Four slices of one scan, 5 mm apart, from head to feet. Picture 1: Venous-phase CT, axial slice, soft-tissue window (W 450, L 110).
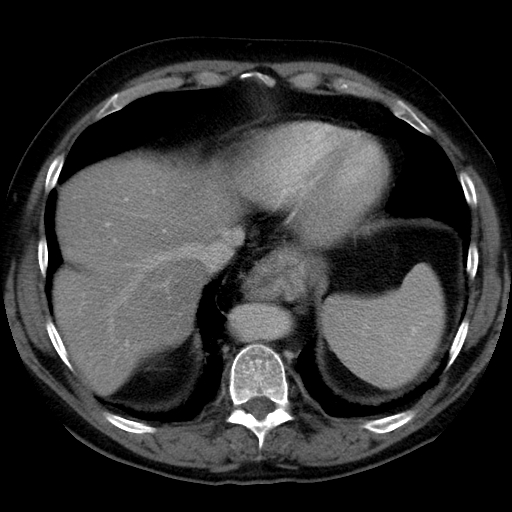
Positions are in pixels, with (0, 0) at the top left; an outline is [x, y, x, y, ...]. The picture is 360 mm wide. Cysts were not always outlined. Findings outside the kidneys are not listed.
Edge of the cyst in the right kidney: 1.2 × 0.8 cm; outline [152, 355, 158, 355, 159, 357, 153, 367, 150, 367, 148, 364, 144, 363, 144, 360, 146, 358].
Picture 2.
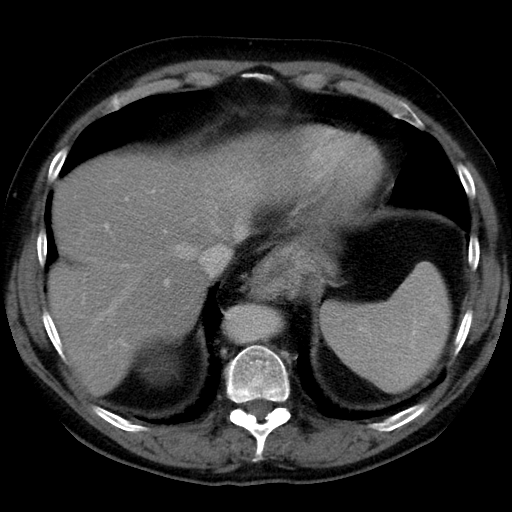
The outer part of the cyst in the right kidney is seen (3.5 cm in long axis); outline [155, 339, 163, 339, 173, 342, 173, 350, 177, 355, 179, 369, 177, 377, 173, 375, 170, 382, 161, 385, 152, 384, 146, 381, 140, 371, 134, 369, 132, 365, 134, 351, 141, 347, 143, 342].
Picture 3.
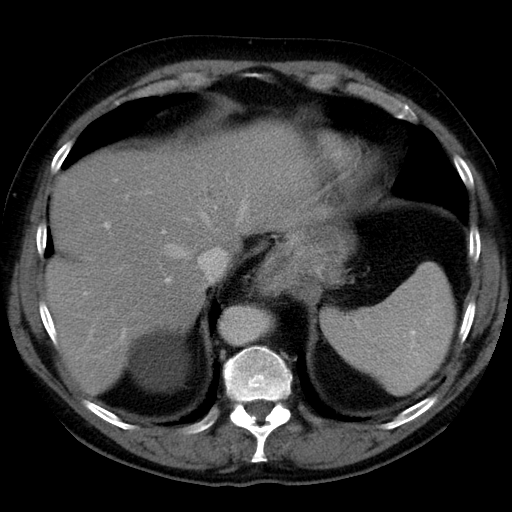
The picture shows the edge of the cyst in the right kidney, 4.7 × 4.5 cm; outline [158, 330, 180, 335, 189, 356, 188, 369, 182, 385, 166, 391, 147, 389, 136, 382, 128, 368, 128, 353, 134, 340].
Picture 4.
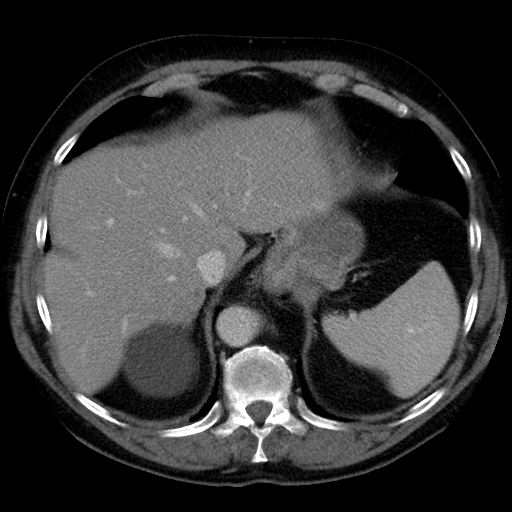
A cyst in the right kidney is seen (5.5 cm in long axis, about 5 HU); outline [157, 323, 179, 326, 186, 330, 195, 353, 197, 369, 192, 379, 180, 393, 171, 396, 143, 394, 129, 382, 122, 368, 128, 338].